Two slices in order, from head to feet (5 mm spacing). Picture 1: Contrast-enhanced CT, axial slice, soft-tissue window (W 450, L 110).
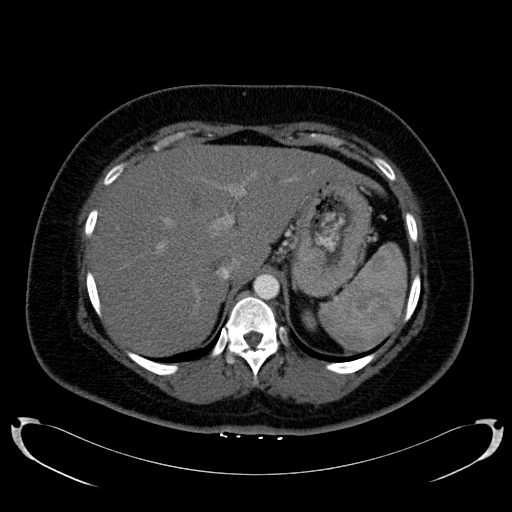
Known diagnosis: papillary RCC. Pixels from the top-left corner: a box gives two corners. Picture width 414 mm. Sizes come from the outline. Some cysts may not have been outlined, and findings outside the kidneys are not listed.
[{"finding": "left kidney", "details": "18 × 11 mm, about 50 HU", "box": "x1=301 y1=310 x2=316 y2=330"}]
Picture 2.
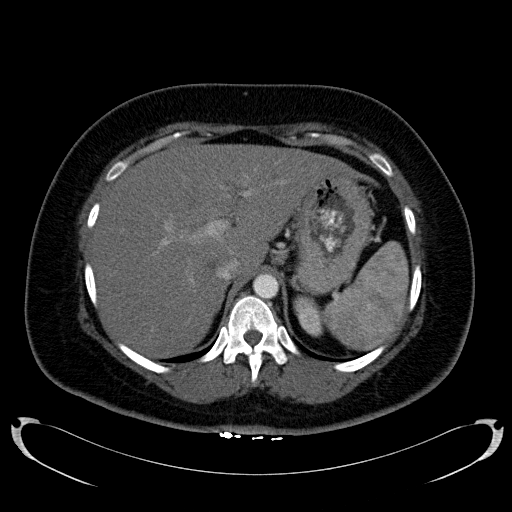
[{"finding": "left kidney", "details": "39 mm in long axis, averaging 125 HU", "box": "x1=292 y1=294 x2=324 y2=337"}]